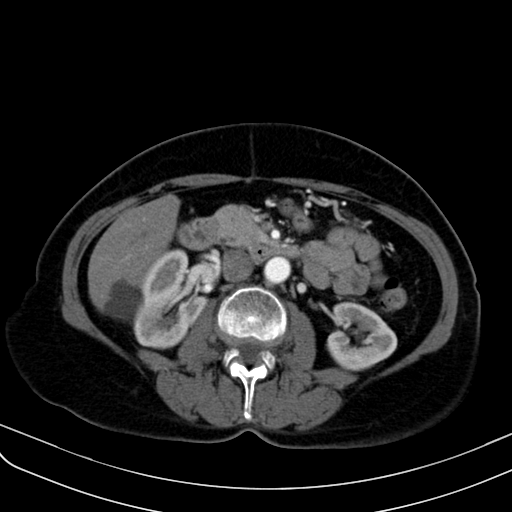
Picture 1: Contrast-enhanced CT (arterial phase), axial slice, soft-tissue window (W 450, L 110).
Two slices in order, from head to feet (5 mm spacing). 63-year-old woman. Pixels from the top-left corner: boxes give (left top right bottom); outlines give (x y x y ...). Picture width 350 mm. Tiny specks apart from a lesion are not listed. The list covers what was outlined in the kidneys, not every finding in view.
FINDINGS:
1. Right renal cyst: 26 × 19 mm, about 0 HU; outline (125 287 139 287 141 292 142 293 143 302 138 307 131 322 129 322 127 319 114 316 111 313 111 305 113 301 115 295).
2. The picture shows the right kidney, 72 × 47 mm; outline (173 249 181 249 187 254 190 266 193 267 198 276 199 294 205 296 206 303 201 314 176 345 165 348 141 345 135 337 132 324 138 308 144 301 138 285 150 264 162 253).
3. A tumor in the middle part of the left kidney is seen (20 × 15 mm, mean 115 HU); outline (351 303 360 310 360 318 346 325 337 324 332 317 333 307 338 304).
4. Left kidney: 50 × 44 mm; box (327 302 397 370).
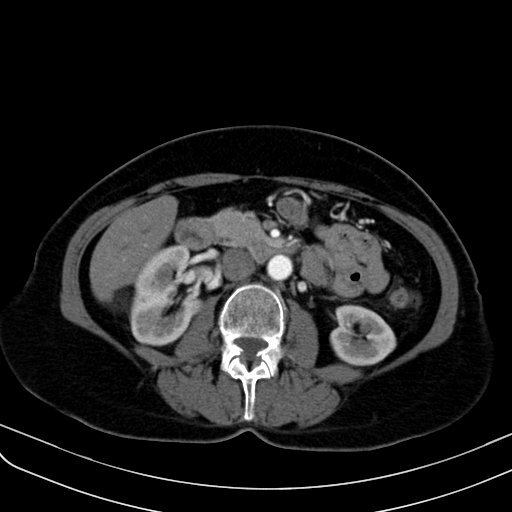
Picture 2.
FINDINGS:
1. The picture shows the edge of the right renal cyst, 10 × 5 mm; box (118 296 126 308).
2. The picture shows the right kidney, 73 mm in long axis; outline (177 245 184 246 189 251 195 270 198 296 202 302 199 311 176 340 158 346 139 342 134 337 129 322 129 309 137 274 144 263 161 249).
3. The left kidney is seen (49 mm in long axis); outline (347 304 359 305 379 315 394 333 396 342 394 350 383 360 367 365 353 365 341 360 333 351 329 338 331 331 337 326 335 313 337 307).
IMPRESSION: Pathology of the tumor in the middle part of the left kidney: clear cell renal cell carcinoma.